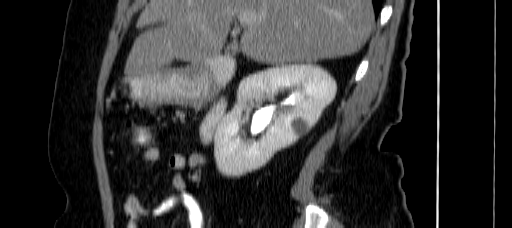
Delayed-phase CT, sagittal reformat, soft-tissue window (W 400, L 90).
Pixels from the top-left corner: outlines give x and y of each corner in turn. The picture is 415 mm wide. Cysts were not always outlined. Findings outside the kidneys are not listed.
The picture shows the right kidney, 12.1 × 6.7 cm; <outline>307 62 311 65 321 65 334 77 336 84 334 98 323 110 315 125 309 128 302 116 295 116 291 120 292 131 299 136 290 147 277 151 260 168 235 178 218 171 214 155 215 132 222 117 233 106 242 77 274 65 301 65</outline>. Cyst in the middle part of the right kidney: 1.7 cm in long axis; <outline>295 117 303 117 308 126 308 131 301 137 295 134 291 125 291 121</outline>.